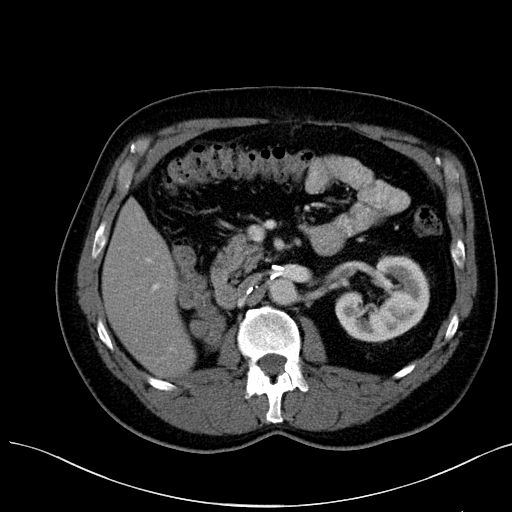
Picture 1: Contrast-enhanced CT, axial slice, soft-tissue window.
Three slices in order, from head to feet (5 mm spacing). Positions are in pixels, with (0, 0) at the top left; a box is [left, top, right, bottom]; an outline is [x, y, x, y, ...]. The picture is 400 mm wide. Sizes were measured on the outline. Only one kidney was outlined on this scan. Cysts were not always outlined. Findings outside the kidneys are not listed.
[{"finding": "left kidney", "details": "77 × 54 mm", "outline": "[386, 255, 400, 255, 411, 259, 425, 276, 429, 293, 427, 306, 419, 322, 401, 334, 382, 341, 365, 341, 351, 336, 336, 315, 336, 301, 350, 290, 361, 294, 364, 304, 371, 303, 379, 305, 385, 292, 373, 284, 369, 274, 379, 258]"}]
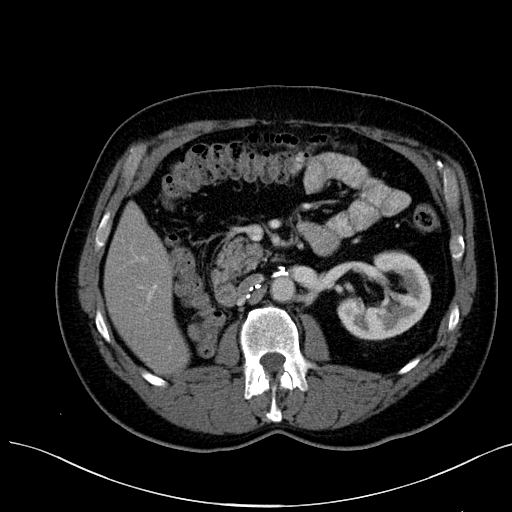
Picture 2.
[{"finding": "left kidney", "outline": "[382, 252, 401, 252, 409, 255, 420, 265, 430, 288, 429, 303, 420, 320, 401, 333, 378, 340, 359, 338, 349, 332, 337, 313, 341, 300, 353, 294, 366, 305, 379, 302, 385, 298, 383, 287, 367, 276, 374, 256]"}]
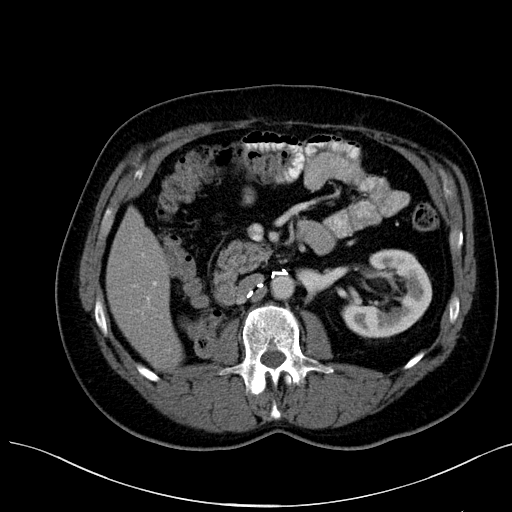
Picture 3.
[{"finding": "left kidney (part 1 of 2)", "box": "[362, 281, 372, 290]"}, {"finding": "left kidney (part 2 of 2)", "outline": "[383, 250, 399, 250, 411, 253, 424, 270, 431, 285, 431, 299, 420, 319, 406, 329, 385, 337, 365, 337, 351, 330, 341, 312, 353, 296, 358, 294, 363, 304, 367, 305, 370, 301, 381, 301, 386, 296, 387, 301, 379, 307, 387, 312, 392, 307, 399, 306, 400, 302, 395, 297, 406, 292, 396, 276, 395, 289, 384, 278, 365, 277, 371, 267, 371, 254]"}]